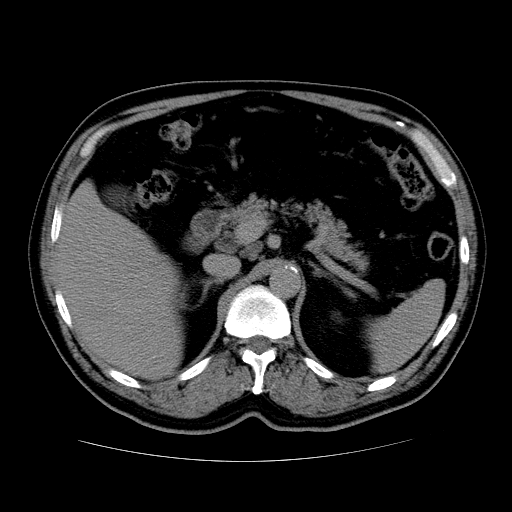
Picture 1: Axial slice of a contrast-enhanced CT (delayed phase), soft-tissue window (W 300, L 70).
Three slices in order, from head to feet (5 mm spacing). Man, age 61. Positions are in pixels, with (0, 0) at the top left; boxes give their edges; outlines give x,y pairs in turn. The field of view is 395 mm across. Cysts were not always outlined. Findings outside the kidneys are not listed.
- Left kidney: 0.9 cm in long axis; box (left=332, top=312, right=341, bottom=321)
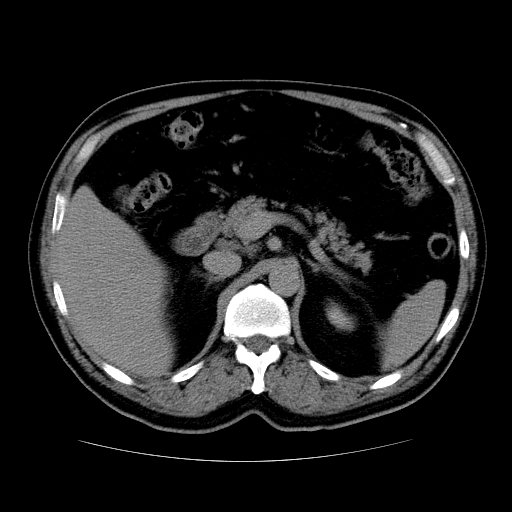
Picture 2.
- Left kidney: 3.0 × 1.7 cm; outline (329,300,332,300,342,306,347,313,353,315,355,318,355,326,354,330,350,331,340,331,337,330,332,325,326,315,325,310)
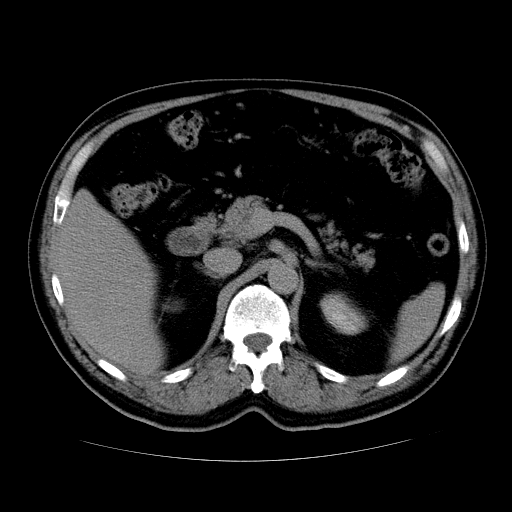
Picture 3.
- Right kidney: 1.3 × 0.8 cm; outline (180,301,181,308,173,311,165,309,165,304,168,302)
- Left kidney: 4.2 cm in long axis; outline (333,292,343,293,365,313,367,320,366,330,354,334,335,331,325,320,319,305,322,297)